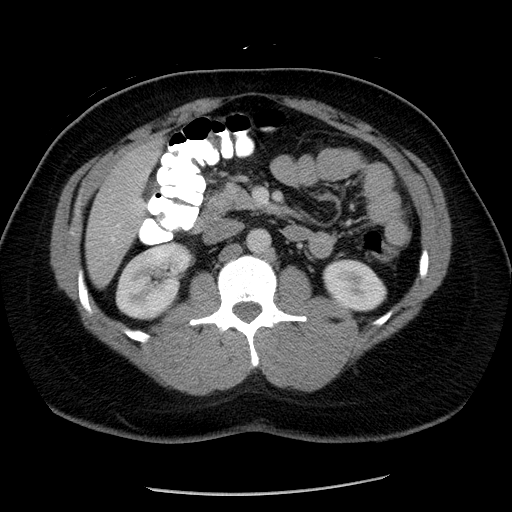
Contrast-enhanced CT (venous phase), axial slice, soft-tissue window (W 360, L 60).
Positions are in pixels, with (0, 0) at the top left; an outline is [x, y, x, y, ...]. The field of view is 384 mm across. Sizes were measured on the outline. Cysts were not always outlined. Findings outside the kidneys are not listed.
The picture shows the right kidney, 69 × 46 mm, averaging 125 HU; outline [172, 242, 189, 249, 191, 259, 180, 280, 176, 298, 163, 313, 151, 319, 140, 319, 118, 309, 116, 303, 118, 281, 123, 269, 134, 256, 149, 248]. The left kidney is seen (51 × 36 mm, mean 130 HU); outline [344, 259, 365, 264, 381, 279, 386, 290, 385, 298, 376, 308, 365, 311, 343, 306, 329, 296, 325, 287, 323, 272, 327, 265].